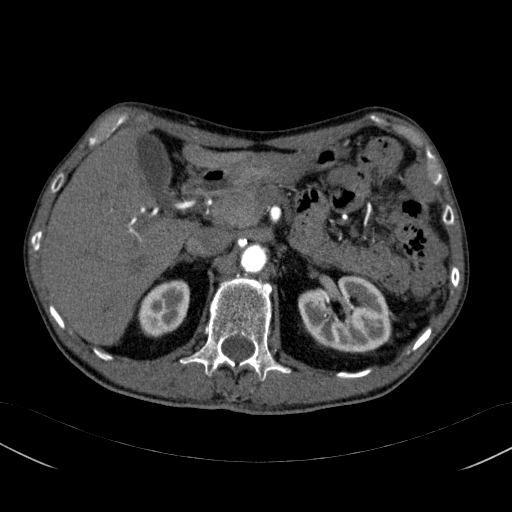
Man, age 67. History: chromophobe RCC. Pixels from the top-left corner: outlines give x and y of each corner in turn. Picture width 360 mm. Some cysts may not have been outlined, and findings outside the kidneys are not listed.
- Right kidney: 4.6 cm in long axis; <outline>171 280 181 280 187 283 189 289 189 304 186 315 174 330 157 336 145 334 139 319 139 311 145 295 152 289</outline>
- Left kidney: 7.0 × 5.5 cm; <outline>342 276 364 278 383 295 389 312 389 337 377 348 363 352 342 351 324 346 307 332 298 307 299 295 308 290 336 286</outline>
Axial slice of an arterial-phase CT, soft-tissue window (W 450, L 110), mean of 3 thin slices.